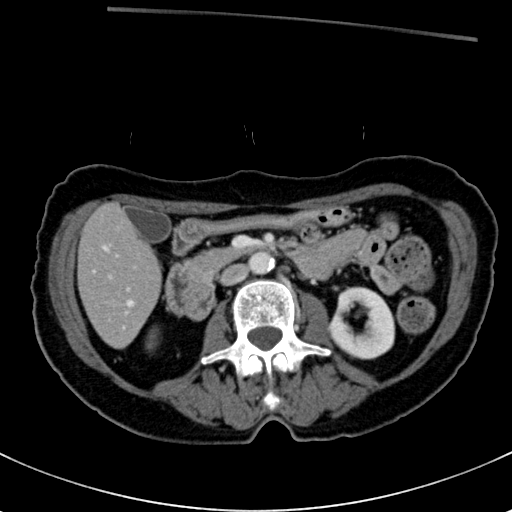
Contrast-enhanced CT (venous phase), axial slice, soft-tissue window (W 400, L 90).
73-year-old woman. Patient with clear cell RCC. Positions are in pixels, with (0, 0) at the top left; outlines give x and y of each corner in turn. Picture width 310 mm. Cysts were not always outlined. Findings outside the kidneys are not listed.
The right kidney is seen (14 mm in long axis, mean 20 HU); <outline>152 329 157 329 156 346 152 349 147 349 146 347 147 336</outline>. Left kidney: 46 × 40 mm; <outline>349 287 365 287 383 297 392 313 394 322 392 347 377 357 359 358 352 356 333 342 329 332 329 323 337 309 339 293</outline>.